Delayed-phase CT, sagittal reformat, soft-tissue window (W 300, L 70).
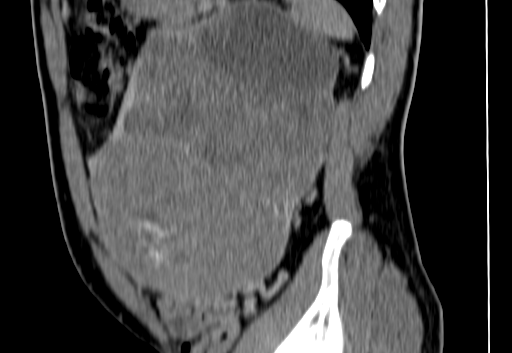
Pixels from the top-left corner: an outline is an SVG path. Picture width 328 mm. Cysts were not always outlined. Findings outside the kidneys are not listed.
- Part of the tumor in the left kidney at the edge of the picture: outline M264 0L274 2L291 19L327 37L338 52L333 88L334 106L331 110L326 155L313 186L295 208L282 257L269 276L242 288L234 301L223 308L194 303L172 289L158 290L138 286L130 273L111 257L99 239L98 217L90 182L92 156L107 139L116 122L128 88L130 68L153 26L164 24L179 29L204 18L226 1Z